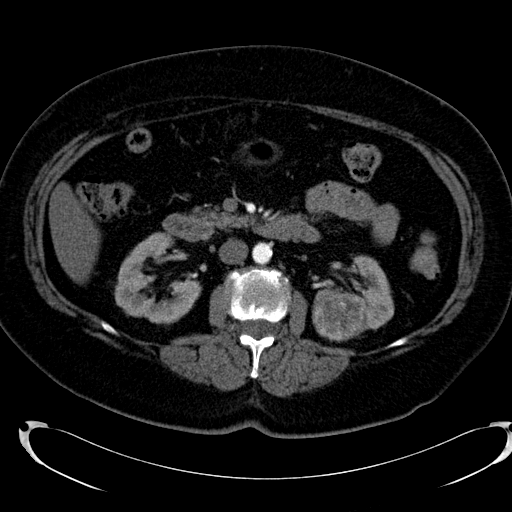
Picture 1: Axial slice of a contrast-enhanced CT (arterial phase), soft-tissue window (W 400, L 90).
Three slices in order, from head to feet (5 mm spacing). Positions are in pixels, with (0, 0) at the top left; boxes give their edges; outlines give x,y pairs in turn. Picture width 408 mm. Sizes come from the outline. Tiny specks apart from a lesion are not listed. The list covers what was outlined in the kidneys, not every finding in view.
Right kidney: outline (154,232,164,232,173,238,172,246,167,250,169,254,173,249,178,259,155,263,150,257,145,260,142,272,155,276,150,285,156,301,171,297,168,285,174,280,184,279,183,274,188,272,193,273,200,285,199,295,191,309,170,323,155,323,143,316,127,314,116,304,114,295,120,265,137,243). The picture shows the left kidney (part 1 of 3), outline (329,280,333,281,336,286,342,288,344,291,323,290,315,296,318,290,326,286). Left kidney (part 2 of 3): 6 × 3 mm; box (left=338, top=276, right=343, bottom=280). The picture shows the left kidney (part 3 of 3), outline (359,255,375,259,391,291,391,318,375,329,363,330,365,302,349,279,351,277,361,283,362,279,358,273,345,270,352,264,353,257). The picture shows a left renal mass, 46 mm in long axis; outline (322,291,351,292,360,296,365,307,363,329,358,335,341,341,330,340,320,335,312,322,312,307,315,296).
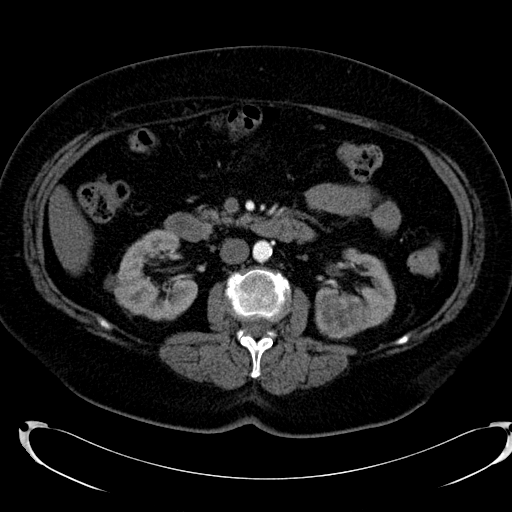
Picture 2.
The right kidney (part 1 of 2) is seen (73 mm in long axis); outline (154,230,172,232,179,237,177,250,180,257,174,260,151,259,150,263,143,265,145,275,160,285,170,277,189,274,197,285,197,294,184,311,171,319,155,320,143,314,132,313,118,304,113,292,120,286,120,279,116,274,126,250,142,235). The right kidney (part 2 of 2) is seen; outline (178,266,183,266,181,268,172,272,166,270,159,270). The left kidney (part 1 of 2) is seen; outline (331,278,337,280,341,290,344,292,339,294,332,291,315,298,316,293,319,289,325,284,327,280). The picture shows the left kidney (part 2 of 2), outline (347,248,355,248,381,261,393,286,395,300,391,314,373,327,363,329,366,321,364,305,355,288,361,285,372,286,370,277,360,275,349,267,340,269,341,275,332,276,343,261,343,252). The picture shows a left renal mass, 44 × 40 mm; outline (331,292,359,297,363,305,365,320,363,328,343,338,331,338,322,333,315,322,316,298).
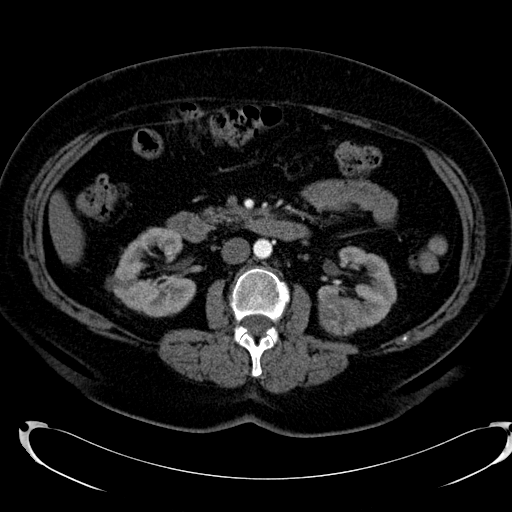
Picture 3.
The picture shows the right kidney, 72 × 68 mm; outline (153,227,178,232,182,248,168,263,163,251,152,247,151,251,157,256,146,253,142,258,147,265,138,278,153,280,163,274,175,274,177,271,165,267,183,263,186,272,185,277,193,280,196,287,195,295,182,310,157,317,128,308,112,291,120,285,119,279,114,274,124,248,141,232). Left kidney (part 1 of 3): outline (336,279,342,281,342,285,346,288,345,291,345,295,350,297,343,296,343,294,340,292,339,295,334,294,328,295,318,300,317,294,318,290,322,286,330,283,331,280). Left kidney (part 2 of 3): 10 × 6 mm; box (left=330, top=267, right=342, bottom=275). The left kidney (part 3 of 3) is seen; outline (355,247,373,253,388,265,396,298,387,315,372,326,363,327,361,304,352,298,358,297,354,289,355,285,369,283,371,278,364,266,360,266,358,269,340,266,339,252,342,248). A left renal mass is seen (40 mm in long axis); outline (333,295,358,300,363,316,362,327,346,335,334,335,320,326,319,322,318,305,319,301).
The left renal mass proved to be clear cell RCC.